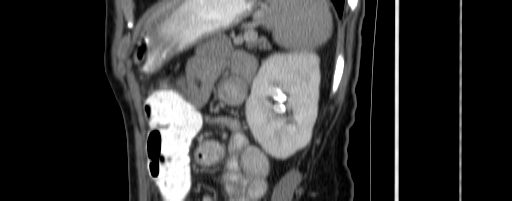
TECHNIQUE: Sagittal reformat of a contrast-enhanced CT, soft-tissue window (W 450, L 110).
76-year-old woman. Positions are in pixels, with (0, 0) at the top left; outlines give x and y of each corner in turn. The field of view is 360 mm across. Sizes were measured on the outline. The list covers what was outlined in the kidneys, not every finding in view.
FINDINGS: The left kidney is seen (8.0 × 5.1 cm); <outline>309 51 315 53 319 59 320 79 316 119 307 145 285 159 277 159 267 153 255 140 246 121 245 103 263 60 274 53</outline>.